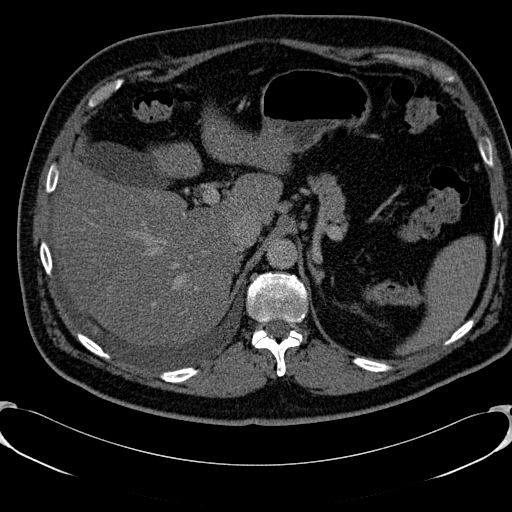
Axial slice of a venous-phase CT, soft-tissue window (W 450, L 110).
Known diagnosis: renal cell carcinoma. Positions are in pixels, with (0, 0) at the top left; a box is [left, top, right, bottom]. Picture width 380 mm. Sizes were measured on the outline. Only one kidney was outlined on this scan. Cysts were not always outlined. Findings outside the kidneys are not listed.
[{"finding": "small part of the left kidney", "box": "[358, 308, 359, 309]"}]